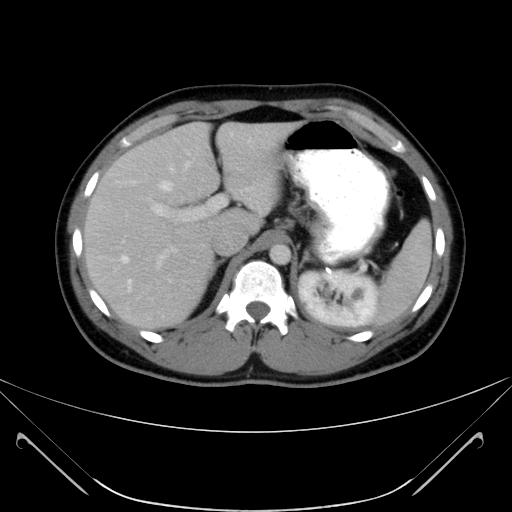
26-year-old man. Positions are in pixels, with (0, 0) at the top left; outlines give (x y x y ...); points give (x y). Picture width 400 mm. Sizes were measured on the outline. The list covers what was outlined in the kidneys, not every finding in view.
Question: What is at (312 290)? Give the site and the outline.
Answer: Left kidney, 6.8 cm in long axis; outline (312 269 347 269 371 276 378 292 373 323 356 327 327 325 311 318 303 309 299 298 298 282 301 272).
Contrast-enhanced CT (venous phase), axial slice, soft-tissue window.